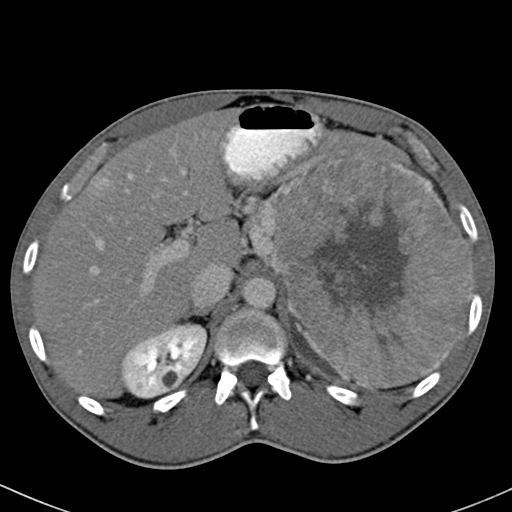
Picture 1: Axial slice of a contrast-enhanced CT, soft-tissue window (W 450, L 110).
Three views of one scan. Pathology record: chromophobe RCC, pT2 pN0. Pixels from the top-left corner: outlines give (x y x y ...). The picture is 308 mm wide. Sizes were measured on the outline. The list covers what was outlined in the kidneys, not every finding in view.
FINDINGS:
1. Right kidney: 60 × 37 mm; outline (178 324 197 324 206 329 206 344 201 358 178 388 152 398 138 398 128 392 121 378 123 356 133 345).
2. Cyst in the upper pole of the right kidney: 12 mm in long axis; outline (171 369 177 373 177 379 172 387 166 387 162 383 161 379 166 370).
3. The region outlined for the tumor in the left kidney is seen; outline (357 158 392 162 413 172 440 198 470 249 473 287 466 306 463 334 438 367 410 383 388 388 362 388 335 374 314 353 304 337 301 325 288 307 287 288 273 267 270 256 274 245 274 203 292 182 307 175 318 164 329 159).
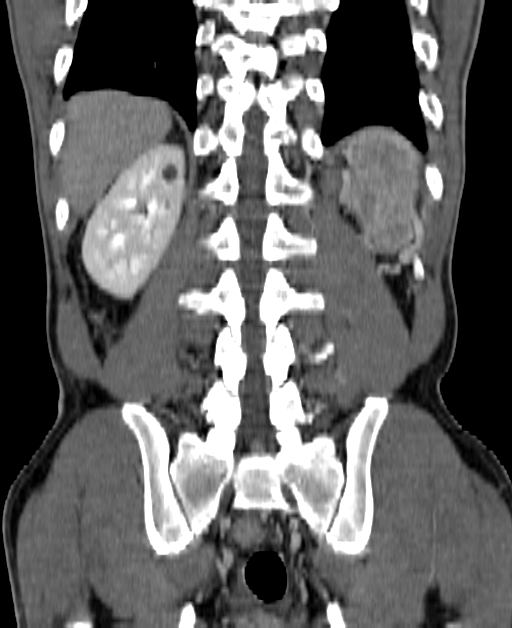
Picture 2: Contrast-enhanced CT, coronal reformat, soft-tissue window.
FINDINGS:
1. The right kidney is seen (100 × 51 mm); outline (156 145 180 145 186 156 186 196 175 232 160 263 139 292 131 298 115 298 93 283 82 262 81 244 87 221 117 175 143 151).
2. The picture shows a cyst in the upper pole of the right kidney, 12 × 10 mm; outline (168 164 172 164 176 166 177 170 177 177 173 182 170 183 166 182 162 177 161 172 164 166).
3. Edge of the region outlined for the tumor in the left kidney: outline (368 125 382 125 398 131 422 157 420 177 423 186 417 201 420 227 405 247 396 253 378 253 366 247 353 216 339 197 343 182 341 171 346 162 343 153 345 136).
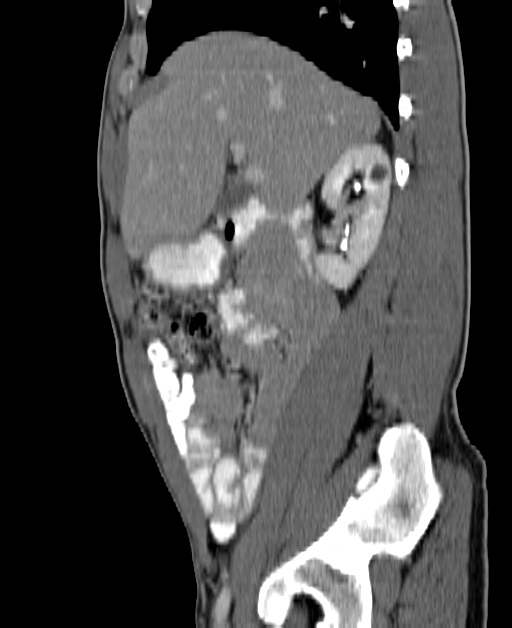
Picture 3: Sagittal reformat of a contrast-enhanced CT, soft-tissue window.
FINDINGS:
1. The right kidney is seen (92 × 42 mm); outline (373 140 383 146 389 160 392 177 388 207 377 247 368 262 348 287 336 288 320 277 315 267 315 256 319 250 329 247 333 241 328 226 333 216 322 203 320 190 324 175 343 150 350 145 363 145).
2. The picture shows a cyst in the upper pole of the right kidney, 13 mm in long axis; outline (381 164 385 166 387 173 382 182 373 183 369 178 370 171 373 166).
In three dimensions the cyst in the upper pole of the right kidney is 12 × 10 × 12 mm (long axis, short axis, height), with a volume near 0.7 mL.